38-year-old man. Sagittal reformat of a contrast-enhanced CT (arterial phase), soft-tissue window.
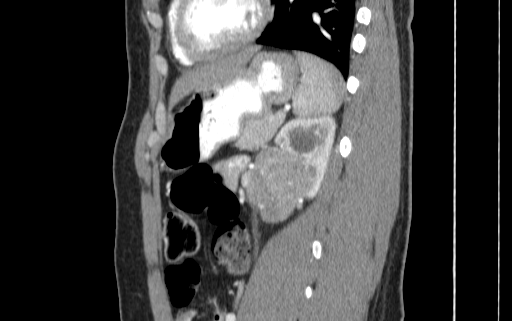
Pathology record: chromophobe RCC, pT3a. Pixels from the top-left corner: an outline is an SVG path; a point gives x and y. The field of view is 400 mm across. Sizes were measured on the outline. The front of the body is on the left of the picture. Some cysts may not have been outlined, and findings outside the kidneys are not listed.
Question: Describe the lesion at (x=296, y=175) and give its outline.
Answer: Tumor in the left kidney, 6.0 × 5.0 cm; outline M272 146L301 157L308 166L311 181L300 205L287 218L278 222H266L248 201L246 185L254 156L263 148Z.
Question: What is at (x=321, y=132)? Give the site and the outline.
Answer: Left kidney; outline M329 115L335 121V132L323 179L315 195L301 202L312 181L309 166L301 157L275 147L276 134L290 119H312Z.